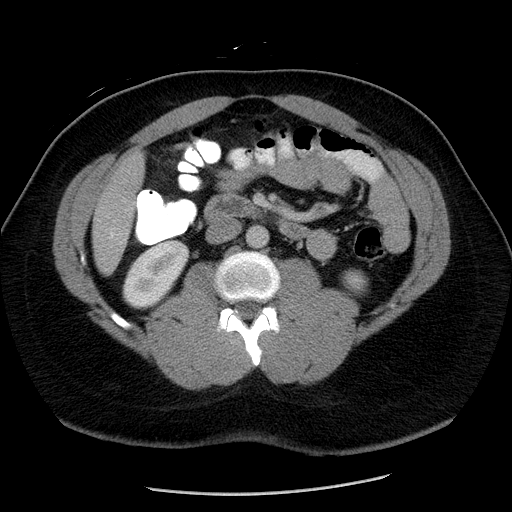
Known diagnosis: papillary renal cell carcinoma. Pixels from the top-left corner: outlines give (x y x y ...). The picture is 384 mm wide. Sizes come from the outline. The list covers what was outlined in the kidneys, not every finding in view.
FINDINGS:
1. The right kidney is seen (62 mm in long axis, mean 135 HU); outline (169 240 182 242 188 249 187 261 163 299 142 308 127 304 123 297 123 284 131 264 139 254).
2. Left kidney: 22 × 17 mm, averaging 60 HU; outline (349 269 354 269 362 271 367 279 366 291 361 294 356 294 345 288 342 281 342 275 345 271).
Contrast-enhanced CT (venous phase), axial slice, soft-tissue window (W 360, L 60).